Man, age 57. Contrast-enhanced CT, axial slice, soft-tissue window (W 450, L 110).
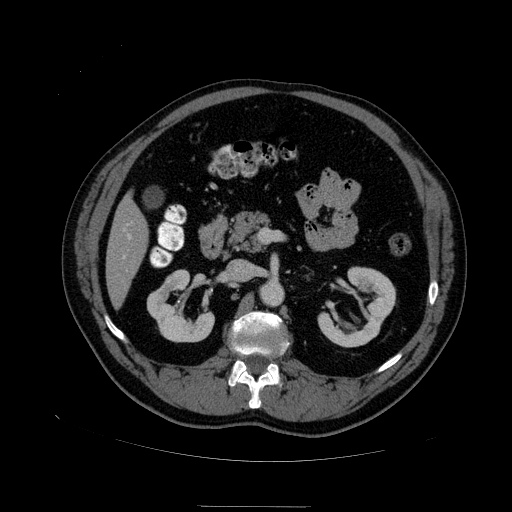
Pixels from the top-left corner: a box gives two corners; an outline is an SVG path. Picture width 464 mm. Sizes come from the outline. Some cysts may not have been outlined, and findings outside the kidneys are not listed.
FINDINGS:
1. The right kidney is seen; outline M181 269L189 273V285L192 282L194 284L184 302L185 318L195 320L203 311V301L214 316L211 332L197 342H175L165 338L147 310L149 294L171 272Z.
2. The picture shows the left kidney (part 1 of 2), 8 mm in long axis; box x1=353 y1=316 x2=359 y2=322.
3. The picture shows the left kidney (part 2 of 2), outline M367 267L381 272L395 287L396 301L379 332L368 343L357 347H344L330 341L321 332L317 317L321 311L328 312V308L324 307L330 302L338 301L335 309L350 326L359 329L367 322L357 300L340 290L343 281L351 285L347 274L348 269Z.